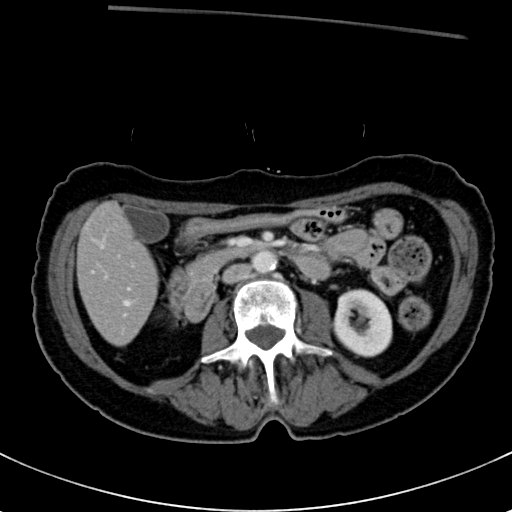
Picture 1: Axial slice of a contrast-enhanced CT (venous phase), soft-tissue window (W 400, L 90).
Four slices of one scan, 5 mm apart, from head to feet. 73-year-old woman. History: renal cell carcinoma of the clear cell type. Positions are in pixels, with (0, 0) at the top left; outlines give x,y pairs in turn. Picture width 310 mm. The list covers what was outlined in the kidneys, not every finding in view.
[{"finding": "left kidney", "details": "43 × 36 mm", "outline": "(358,288,378,296,387,307,392,320,392,338,388,346,382,352,369,357,360,356,345,347,333,329,339,296,344,292)"}]
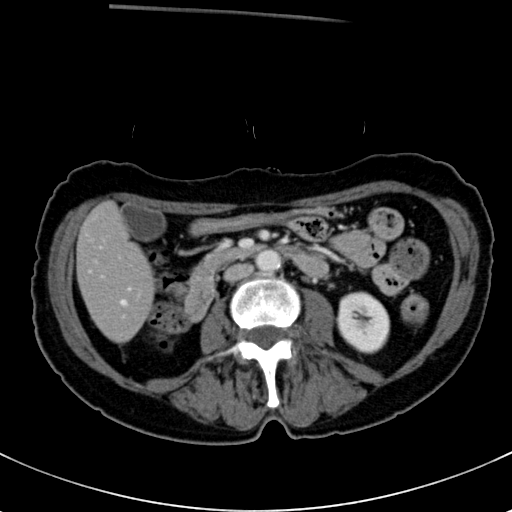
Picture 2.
[{"finding": "left kidney", "details": "40 × 31 mm, mean 185 HU", "outline": "(366,292,382,303,387,312,387,341,375,352,358,351,344,341,339,332,339,303,348,293)"}]
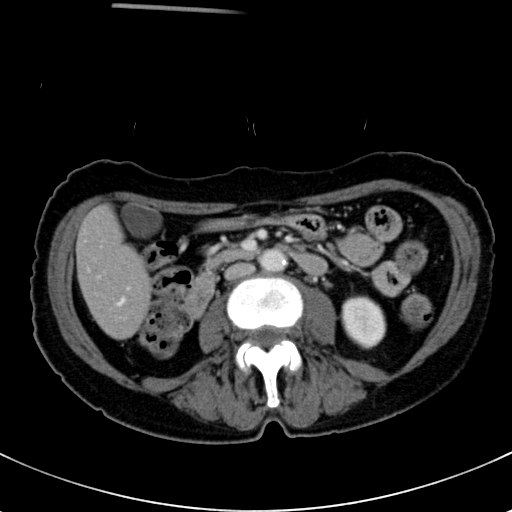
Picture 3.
[{"finding": "left kidney", "details": "34 × 27 mm, about 190 HU", "outline": "(366,296,377,303,382,310,385,319,385,333,382,340,374,347,360,347,350,340,345,333,341,314,343,302,347,298)"}]
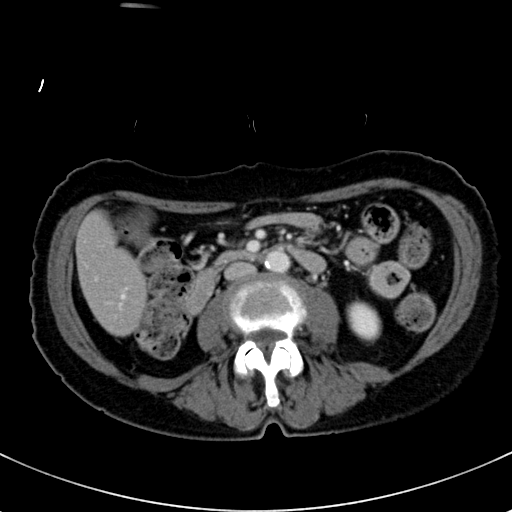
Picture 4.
[{"finding": "left kidney", "details": "28 mm in long axis", "outline": "(354,301,363,301,377,311,382,326,379,336,371,342,364,341,350,330,347,319,347,307,349,303)"}]